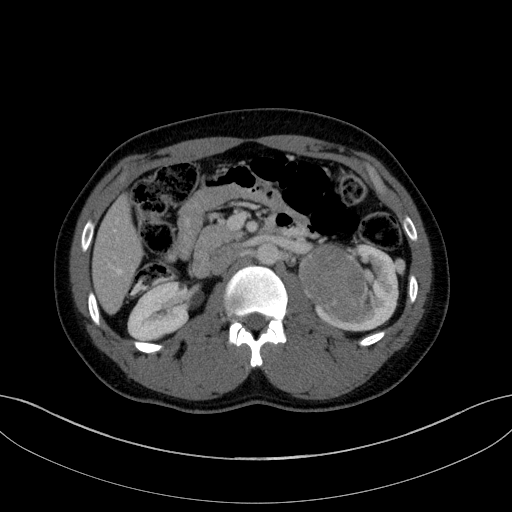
Picture 1: Axial slice of a venous-phase CT, soft-tissue window (W 450, L 110), mean of 3 thin slices.
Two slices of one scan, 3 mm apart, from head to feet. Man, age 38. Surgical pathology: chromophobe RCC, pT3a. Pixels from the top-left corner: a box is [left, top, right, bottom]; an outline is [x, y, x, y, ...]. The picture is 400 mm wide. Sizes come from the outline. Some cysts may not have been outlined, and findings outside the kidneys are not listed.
The picture shows the right kidney, 5.8 × 3.8 cm; outline [178, 281, 177, 286, 180, 291, 186, 285, 189, 296, 186, 301, 187, 318, 185, 323, 155, 340, 137, 339, 129, 334, 129, 316, 141, 296, 153, 287, 166, 282]. The picture shows a cyst in the right kidney, 0.7 × 0.5 cm; box [178, 282, 184, 290]. Mass in the left kidney: 6.3 cm in long axis; outline [332, 243, 345, 248, 362, 269, 366, 285, 360, 313, 351, 319, 331, 315, 312, 302, 304, 292, 299, 275, 300, 261, 319, 245]. The picture shows the left kidney, outline [365, 244, 387, 253, 393, 260, 398, 289, 396, 307, 386, 323, 372, 329, 345, 330, 324, 322, 317, 314, 314, 304, 343, 320, 351, 320, 360, 313, 366, 295, 366, 278, 361, 266, 347, 249].
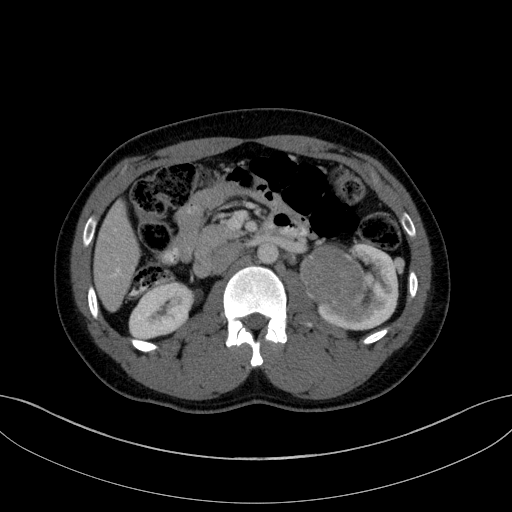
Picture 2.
The picture shows the right kidney, 5.8 cm in long axis; outline [179, 282, 191, 290, 192, 302, 187, 318, 176, 329, 148, 339, 131, 334, 129, 328, 131, 313, 149, 290, 161, 284]. A mass in the left kidney is seen (6.0 × 4.6 cm); outline [327, 243, 346, 250, 363, 271, 364, 293, 357, 310, 348, 315, 336, 314, 310, 298, 301, 279, 300, 266, 303, 257]. Left kidney: outline [361, 243, 390, 255, 396, 269, 398, 295, 396, 308, 385, 322, 370, 329, 354, 330, 325, 321, 318, 312, 317, 304, 324, 305, 340, 316, 348, 316, 357, 310, 366, 289, 364, 272, 358, 261, 346, 250].